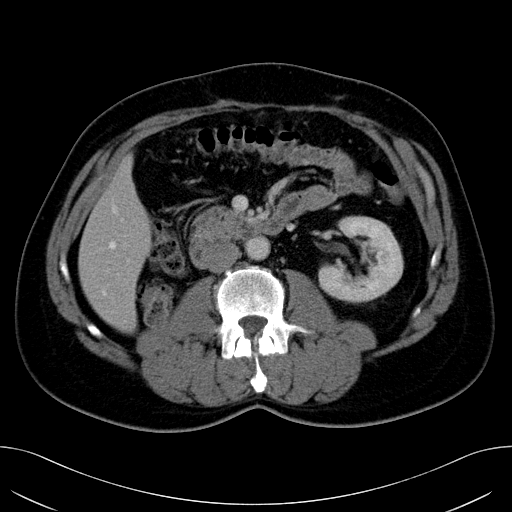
Picture 1: Venous-phase CT, axial slice, soft-tissue window.
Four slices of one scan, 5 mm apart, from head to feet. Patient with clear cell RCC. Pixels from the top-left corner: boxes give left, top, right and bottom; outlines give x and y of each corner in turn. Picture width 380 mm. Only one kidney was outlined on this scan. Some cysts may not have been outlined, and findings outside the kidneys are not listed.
| Finding | Details | Position |
|---|---|---|
| Left kidney (part 1 of 2) | – | <outline>331 243 343 244 347 248 350 257 354 261 352 262 347 256 338 252 328 252 324 251 324 248</outline> |
| Left kidney (part 2 of 2) | 69 × 63 mm | <outline>352 215 372 217 386 223 396 239 403 261 402 274 398 282 384 294 363 302 348 302 329 296 319 286 317 275 322 263 331 263 338 258 352 275 357 267 366 273 365 265 360 264 358 247 345 235 334 233 339 219</outline> |
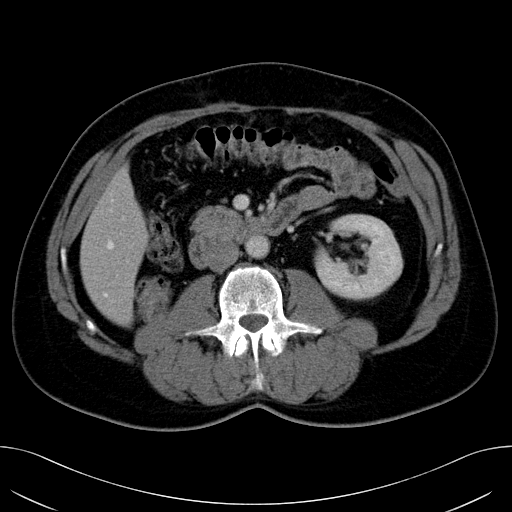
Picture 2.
| Finding | Details | Position |
|---|---|---|
| Left kidney (part 1 of 2) | 8 × 5 mm | <box>340 244 349 250</box> |
| Left kidney (part 2 of 2) | 67 × 64 mm | <outline>352 213 368 214 385 221 393 232 402 259 400 275 387 290 374 297 359 300 328 291 319 280 313 263 314 252 320 244 330 246 332 258 338 257 346 261 362 258 364 252 354 243 358 235 344 237 335 234 330 243 326 243 325 237 330 220</outline> |
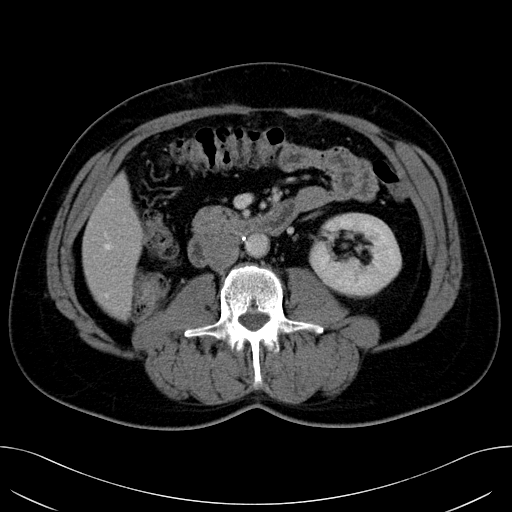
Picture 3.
| Finding | Details | Position |
|---|---|---|
| Left kidney (part 1 of 2) | 6 mm in long axis | <box>342 243 348 248</box> |
| Left kidney (part 2 of 2) | 70 × 63 mm | <outline>359 212 373 215 387 224 396 239 401 268 387 286 373 295 353 297 334 291 322 283 309 263 310 249 321 226 335 215</outline> |
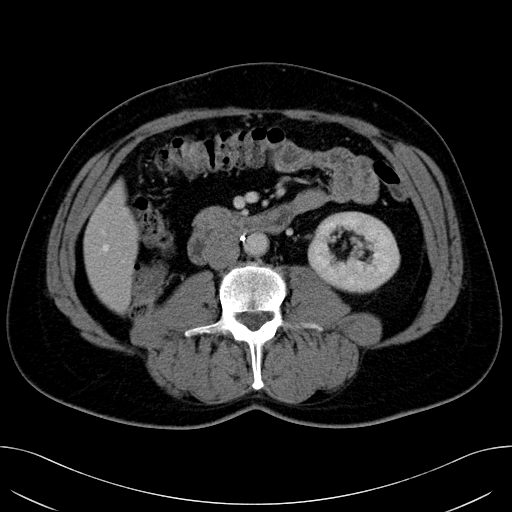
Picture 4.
| Finding | Details | Position |
|---|---|---|
| Left kidney (part 1 of 2) | 7 × 4 mm | <box>342 242 346 250</box> |
| Left kidney (part 2 of 2) | 70 mm in long axis | <outline>358 211 383 221 393 234 400 256 399 265 394 275 376 289 358 293 335 288 319 278 309 265 307 251 314 231 323 218 333 213</outline> |